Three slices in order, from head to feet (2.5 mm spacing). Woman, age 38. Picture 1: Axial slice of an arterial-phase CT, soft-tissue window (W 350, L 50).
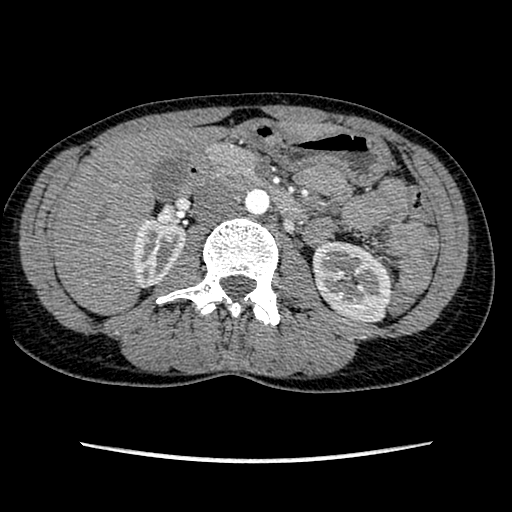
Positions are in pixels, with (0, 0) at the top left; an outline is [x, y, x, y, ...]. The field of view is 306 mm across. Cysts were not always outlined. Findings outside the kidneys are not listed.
FINDINGS:
1. Right kidney: 45 mm in long axis; outline [159, 216, 175, 221, 185, 230, 185, 243, 180, 255, 161, 282, 142, 288, 135, 281, 133, 248, 139, 228, 145, 219].
2. Left kidney: 58 × 41 mm; outline [328, 242, 348, 243, 363, 248, 382, 263, 388, 272, 390, 282, 389, 300, 383, 319, 377, 321, 355, 320, 331, 308, 322, 298, 315, 281, 312, 259, 316, 247].
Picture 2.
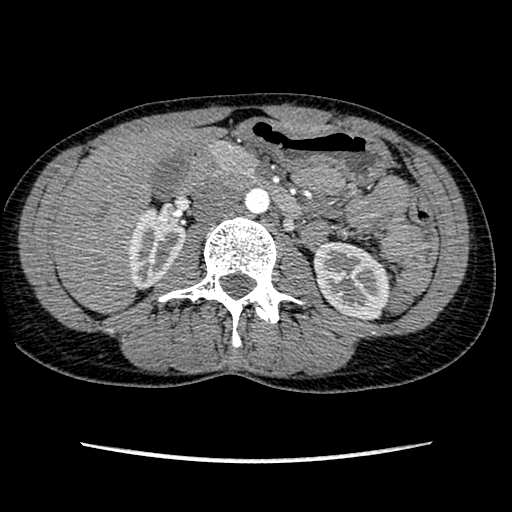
FINDINGS:
1. The right kidney is seen (51 × 32 mm); outline [149, 207, 158, 210, 165, 209, 185, 228, 185, 241, 166, 275, 148, 288, 138, 289, 130, 280, 130, 236, 139, 213].
2. The left kidney is seen (56 mm in long axis); outline [331, 242, 348, 243, 368, 252, 384, 267, 388, 280, 388, 294, 377, 318, 361, 319, 341, 313, 325, 299, 317, 282, 314, 266, 317, 248].
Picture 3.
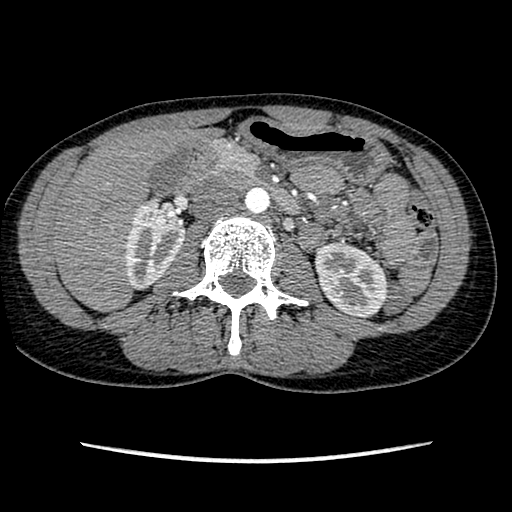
FINDINGS:
1. The right kidney is seen (58 × 33 mm); outline [157, 196, 180, 219, 185, 228, 185, 236, 175, 259, 160, 279, 147, 288, 135, 289, 129, 285, 125, 271, 125, 242, 137, 208].
2. The left kidney is seen (52 × 37 mm); outline [329, 243, 352, 246, 378, 262, 387, 285, 385, 298, 377, 313, 369, 316, 347, 314, 327, 299, 321, 289, 315, 265, 319, 248].